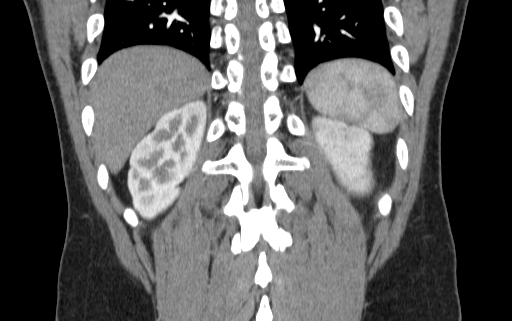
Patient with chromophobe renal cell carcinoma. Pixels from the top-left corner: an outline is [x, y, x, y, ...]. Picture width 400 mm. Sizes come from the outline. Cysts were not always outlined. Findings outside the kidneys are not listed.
The picture shows the right kidney, 103 × 47 mm; outline [203, 101, 206, 109, 204, 132, 192, 168, 179, 185, 175, 200, 153, 218, 144, 218, 133, 205, 128, 187, 130, 160, 134, 148, 153, 130, 161, 115, 189, 102]. Left kidney: 74 × 41 mm; outline [322, 115, 371, 133, 373, 182, 371, 191, 366, 195, 354, 195, 339, 183, 315, 140, 311, 126, 314, 116].
Arterial-phase CT, coronal reformat, soft-tissue window.